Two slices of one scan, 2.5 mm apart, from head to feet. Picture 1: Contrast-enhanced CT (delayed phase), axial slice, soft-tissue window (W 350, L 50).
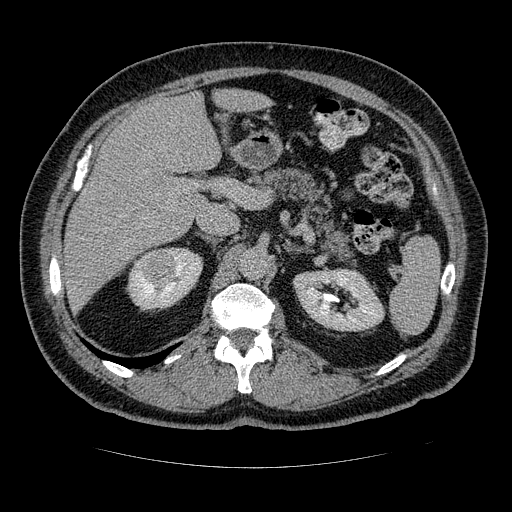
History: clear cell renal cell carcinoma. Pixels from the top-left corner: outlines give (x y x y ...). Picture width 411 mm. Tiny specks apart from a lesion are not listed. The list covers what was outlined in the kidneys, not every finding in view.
FINDINGS:
1. The picture shows a tumor in the upper pole of the right kidney, 3.3 × 3.2 cm, averaging 85 HU; outline (153 249 167 249 175 256 178 265 177 276 173 282 162 288 154 287 145 281 140 269 141 257).
2. The right kidney is seen (averaging 120 HU); outline (165 248 186 248 202 257 202 270 194 287 173 305 161 309 141 310 134 305 126 291 130 270 136 259 144 254 139 264 142 276 153 287 161 289 173 282 178 276 179 268 175 256).
3. Left kidney: 8.0 × 5.2 cm, about 110 HU; outline (336 268 356 270 366 279 383 306 383 319 362 331 326 328 309 318 300 304 293 288 293 278 306 271).
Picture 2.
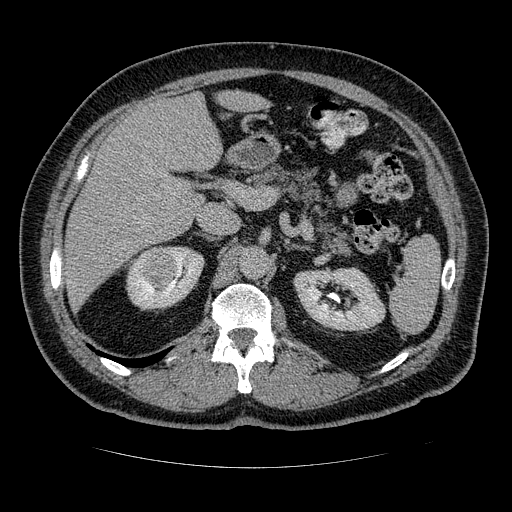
FINDINGS:
1. The picture shows a tumor in the upper pole of the right kidney, 3.4 cm in long axis, averaging 85 HU; outline (150 249 168 249 176 257 179 264 177 277 164 288 155 288 150 285 141 276 139 271 141 258).
2. Right kidney: averaging 115 HU; outline (158 247 187 247 202 254 204 264 196 285 177 304 162 309 142 310 132 303 125 289 130 264 140 253 149 249 140 258 138 271 141 277 156 289 164 289 171 284 180 269 176 256 168 248).
3. The picture shows the left kidney, 8.0 × 5.3 cm; outline (326 268 358 269 373 284 385 307 384 318 381 322 363 331 342 331 325 327 308 316 292 283 296 273).